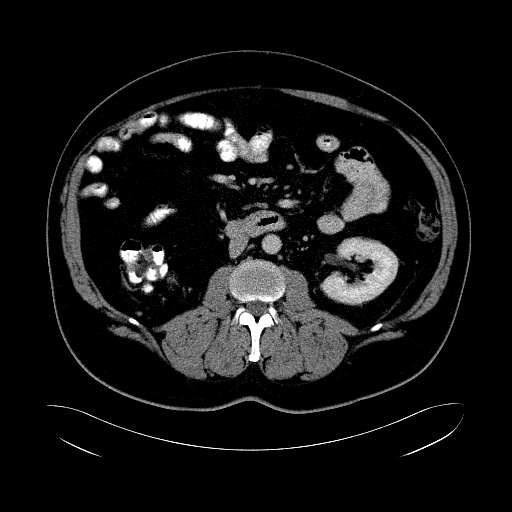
Picture 1: Axial slice of a contrast-enhanced CT (venous phase), soft-tissue window (W 300, L 70).
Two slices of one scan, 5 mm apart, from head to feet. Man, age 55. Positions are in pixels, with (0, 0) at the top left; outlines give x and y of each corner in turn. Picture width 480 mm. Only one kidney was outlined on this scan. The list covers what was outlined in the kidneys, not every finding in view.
FINDINGS: The picture shows the left kidney, <outline>360 237 381 242 397 258 395 277 381 293 361 304 351 305 335 301 323 293 320 285 333 271 341 272 350 283 356 279 362 279 363 274 372 271 373 263 370 259 359 261 352 256 344 261 349 265 338 262 337 247 343 239</outline>.
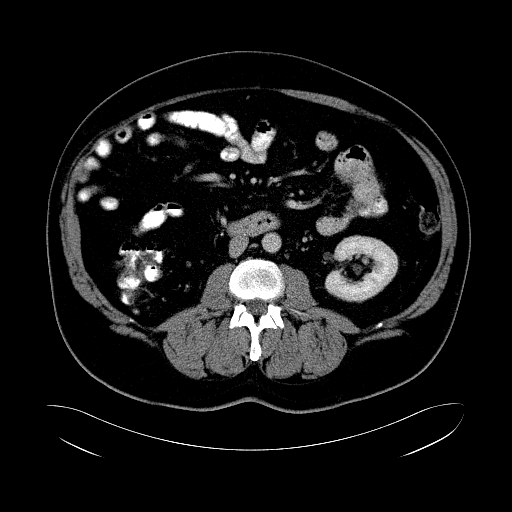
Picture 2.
FINDINGS: Left kidney: 74 × 61 mm; <outline>354 235 376 238 389 246 397 256 397 271 383 289 363 301 347 301 329 293 324 285 326 276 337 268 341 268 342 273 354 281 370 271 370 259 366 262 354 256 341 265 334 259 334 250 338 242</outline>.